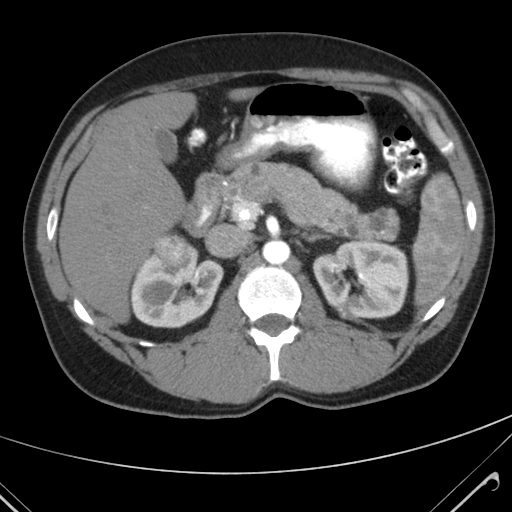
TECHNIQUE: Axial slice of a contrast-enhanced CT (arterial phase), soft-tissue window (W 400, L 40), mean of 3 thin slices.
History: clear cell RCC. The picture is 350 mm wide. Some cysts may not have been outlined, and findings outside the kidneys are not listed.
FINDINGS:
1. The picture shows a tumor in the right kidney, 2.6 cm in long axis, mean 95 HU.
2. The right kidney is seen (6.9 cm in long axis).
3. Left kidney: 6.8 × 5.5 cm.